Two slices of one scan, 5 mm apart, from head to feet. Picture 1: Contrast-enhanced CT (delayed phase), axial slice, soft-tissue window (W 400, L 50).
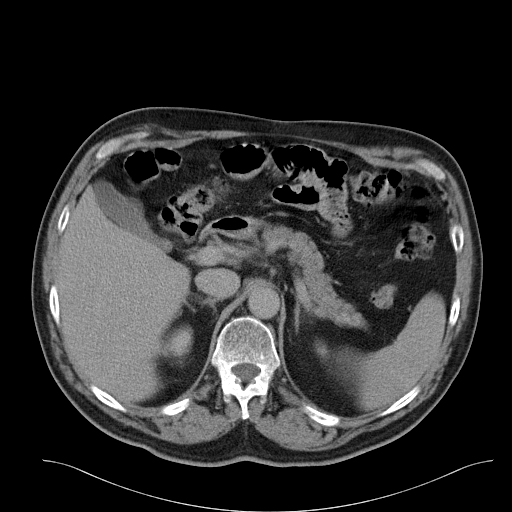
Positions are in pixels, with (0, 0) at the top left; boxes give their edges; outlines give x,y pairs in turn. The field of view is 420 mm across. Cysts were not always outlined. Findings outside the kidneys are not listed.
- Right kidney: 30 mm in long axis, about 55 HU; outline (188,326,192,331,192,341,188,353,184,357,180,358,166,356,166,341,169,336,179,327)
- Left kidney: 6 × 3 mm; box (left=318, top=346, right=324, bottom=350)
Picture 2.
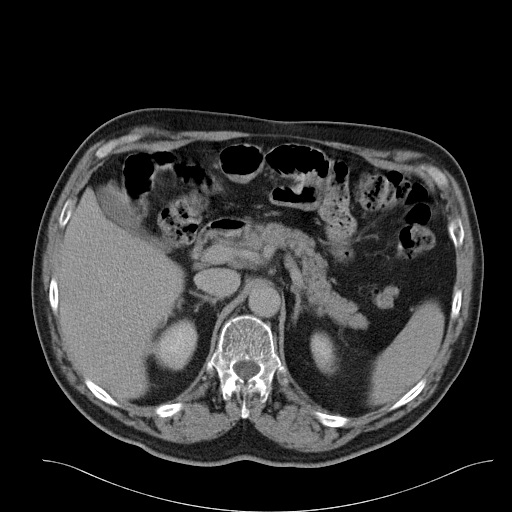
- Right kidney: 46 × 33 mm, mean 90 HU; outline (185,318,192,321,197,332,197,343,186,366,174,370,157,364,152,353,160,333,166,326)
- Left kidney: 37 × 20 mm, averaging 70 HU; outline (315,332,324,332,329,336,335,348,336,367,335,372,330,374,322,372,316,366,310,345,311,336)